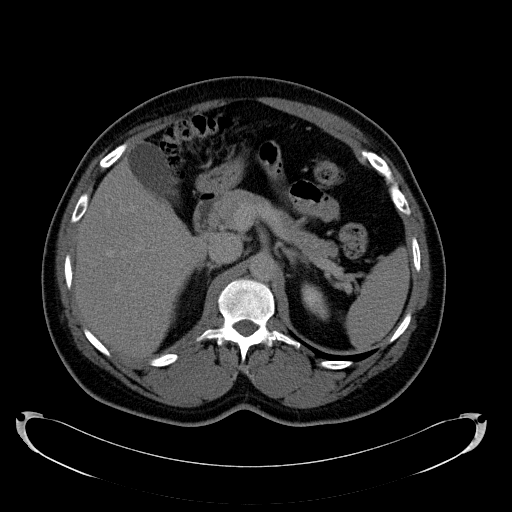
Picture 1: Contrast-enhanced CT, axial slice, soft-tissue window (W 450, L 110).
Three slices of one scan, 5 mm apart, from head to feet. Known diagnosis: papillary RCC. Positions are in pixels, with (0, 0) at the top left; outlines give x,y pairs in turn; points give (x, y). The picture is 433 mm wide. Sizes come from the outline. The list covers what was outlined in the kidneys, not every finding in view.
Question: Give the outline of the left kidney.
Answer: Outline (304,282,308,282,318,287,325,296,325,301,328,305,329,316,325,320,310,313,304,306,302,302,301,289,302,284), 37 × 20 mm.
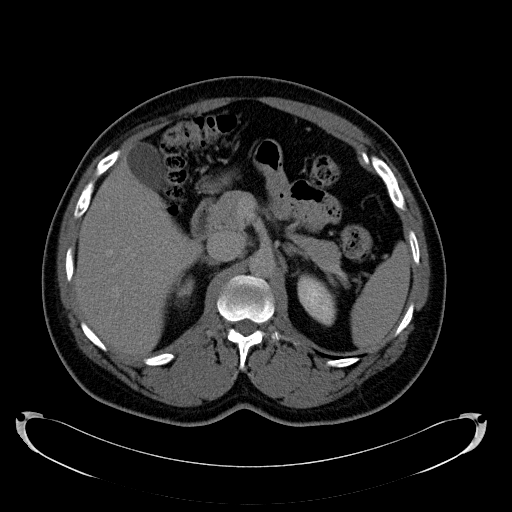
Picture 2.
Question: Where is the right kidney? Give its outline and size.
Answer: Outline (191,277,194,282,192,293,186,299,186,301,177,301,175,292,177,286,184,278), 24 mm in long axis.
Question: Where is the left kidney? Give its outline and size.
Answer: Outline (302,273,309,273,323,281,335,294,336,314,333,325,321,324,303,308,297,293,297,281), 51 mm in long axis.
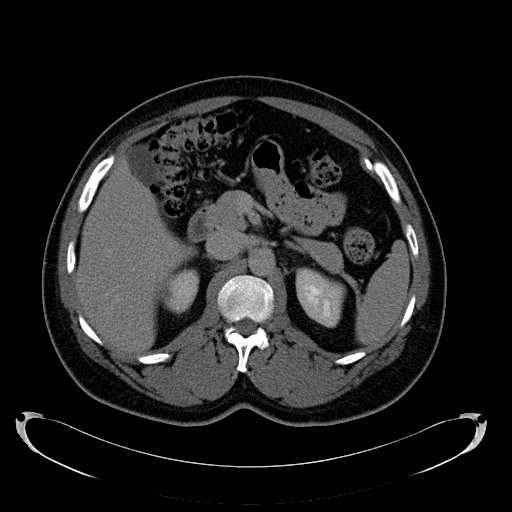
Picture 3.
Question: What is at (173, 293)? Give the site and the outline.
Answer: Right kidney, 43 mm in long axis; outline (186,267,194,268,199,274,199,285,190,308,178,314,163,308,161,290,164,282,178,270).
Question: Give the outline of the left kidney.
Answer: Outline (297,268,312,268,345,287,346,292,337,325,321,325,302,309,295,290), 59 × 41 mm.